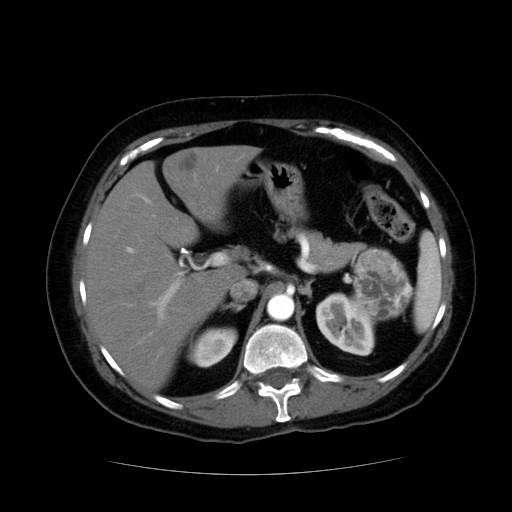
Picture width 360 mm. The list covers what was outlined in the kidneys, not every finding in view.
The picture shows the right kidney, 40 mm in long axis, about 170 HU. Left kidney: 52 × 32 mm. Left renal mass: 54 × 43 mm, mean 110 HU.
The left renal mass proved to be renal cell carcinoma of the clear cell type.
Contrast-enhanced CT, axial slice, soft-tissue window (W 450, L 110).